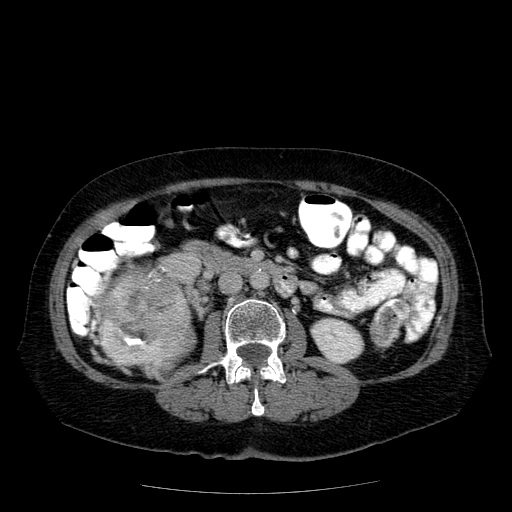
Picture 1: Contrast-enhanced CT (delayed phase), axial slice, soft-tissue window (W 400, L 90).
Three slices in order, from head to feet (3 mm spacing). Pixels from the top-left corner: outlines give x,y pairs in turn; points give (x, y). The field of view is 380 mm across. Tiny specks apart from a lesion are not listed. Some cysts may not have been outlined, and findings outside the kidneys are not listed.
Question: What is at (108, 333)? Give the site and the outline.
Answer: Right kidney, 52 mm in long axis; outline (112,321,158,342,162,357,146,365,126,366,114,363,101,346,102,322).
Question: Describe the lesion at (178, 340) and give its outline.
Answer: Mass in the right kidney, 86 mm in long axis; outline (147,262,163,265,182,284,190,308,195,341,191,350,176,358,172,369,157,376,149,373,148,368,162,356,159,343,125,326,103,320,96,308,97,301,111,289,119,273,131,265).
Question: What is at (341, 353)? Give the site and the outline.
Answer: Left kidney, 42 × 32 mm; outline (323,318,333,318,347,322,360,335,363,344,361,353,357,358,344,363,334,363,328,360,319,351,312,337,310,330,312,324).
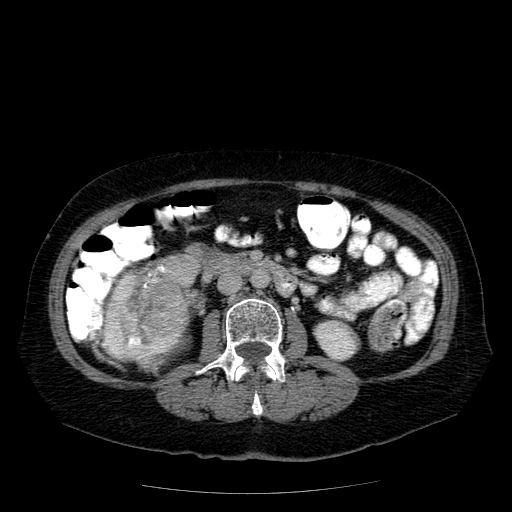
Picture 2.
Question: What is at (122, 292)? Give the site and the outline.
Answer: Right kidney (part 1 of 2), 13 × 12 mm; outline (121,286,127,290,127,293,120,302,111,295,115,287).
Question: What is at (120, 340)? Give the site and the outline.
Answer: Right kidney (part 2 of 2), 57 × 34 mm; outline (125,310,126,313,136,319,143,331,158,338,176,334,176,342,171,352,159,357,136,361,122,361,111,357,102,344,106,312).
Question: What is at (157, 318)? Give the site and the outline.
Answer: Outer part of the mass in the right kidney, 71 × 55 mm; outline (163,265,170,270,181,287,189,307,186,333,189,340,186,348,172,352,177,342,177,334,159,337,144,331,136,319,126,313,125,309,106,312,106,305,110,296,121,303,128,294,125,287,116,286,127,273,140,267).
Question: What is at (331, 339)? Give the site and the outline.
Answer: Left kidney, 37 mm in long axis; outline (327,320,337,320,348,325,359,342,357,351,345,360,330,358,316,340,313,332,315,325).
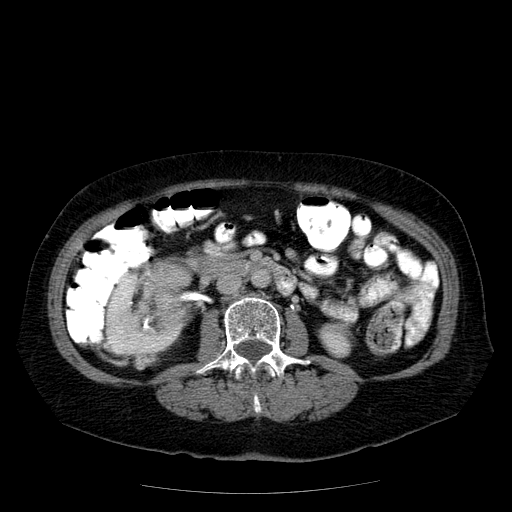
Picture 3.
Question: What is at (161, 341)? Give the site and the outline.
Answer: Right kidney; outline (138,273,140,280,139,306,146,308,161,329,183,326,177,341,165,351,153,355,116,356,106,347,107,308,117,285,127,276).
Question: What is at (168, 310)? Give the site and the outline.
Answer: Outer part of the mass in the right kidney, 52 × 33 mm; outline (153,265,166,269,179,288,180,300,187,308,186,324,172,329,161,329,146,308,139,306,139,271).
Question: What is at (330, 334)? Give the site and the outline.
Answer: Left kidney, 30 mm in long axis; outline (326,323,334,323,343,327,351,344,349,355,344,357,336,357,327,352,318,334,321,325).
The mass in the right kidney proved to be clear cell renal cell carcinoma.